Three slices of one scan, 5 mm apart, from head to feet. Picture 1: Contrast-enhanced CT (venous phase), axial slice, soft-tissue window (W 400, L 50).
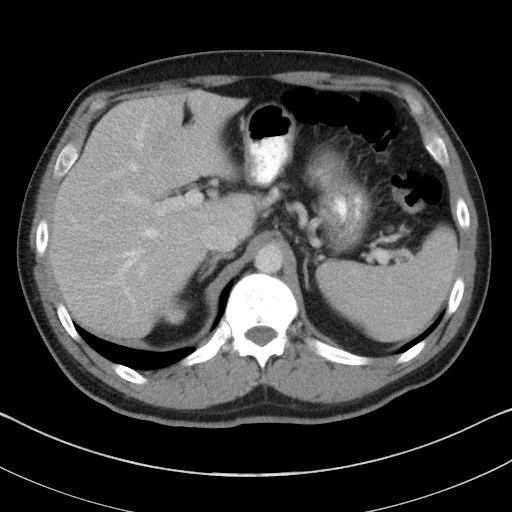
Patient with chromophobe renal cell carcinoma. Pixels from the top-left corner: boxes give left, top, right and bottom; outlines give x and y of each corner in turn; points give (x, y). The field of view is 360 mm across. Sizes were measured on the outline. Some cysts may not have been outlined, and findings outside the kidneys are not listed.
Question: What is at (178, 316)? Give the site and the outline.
Answer: Right kidney, 20 × 16 mm; <outline>179 301 187 305 185 319 176 324 165 321 162 317 164 309 171 303</outline>.
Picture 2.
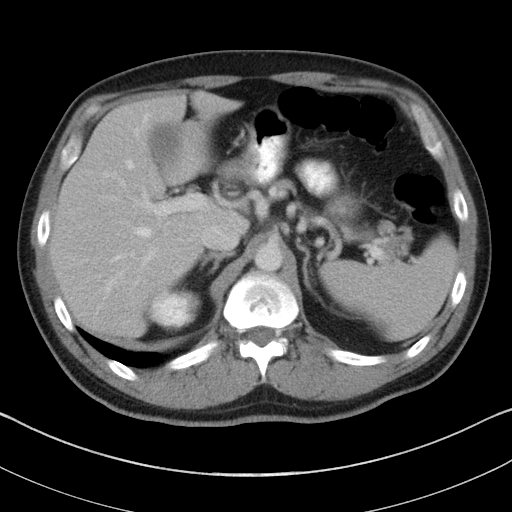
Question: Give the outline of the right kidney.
Answer: <outline>186 290 193 293 187 300 187 309 189 313 195 316 189 324 179 329 177 326 172 324 167 329 150 320 149 308 156 296 164 292</outline>, 36 × 28 mm.
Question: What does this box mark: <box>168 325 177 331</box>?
Answer: Outer part of the right renal cyst (no. 1), 7 × 5 mm.
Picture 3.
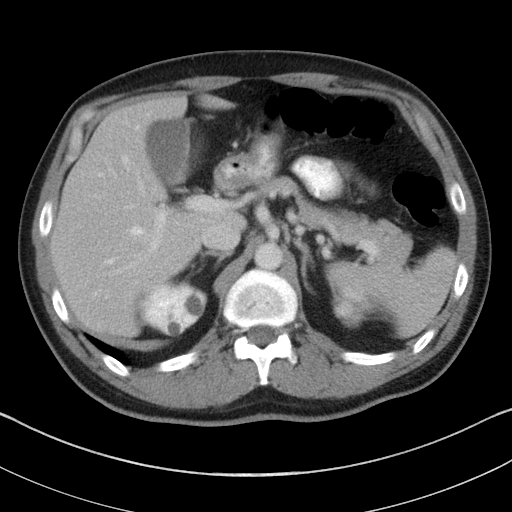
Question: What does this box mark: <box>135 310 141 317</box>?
Answer: Edge of the right renal cyst (no. 2), 6 × 6 mm.
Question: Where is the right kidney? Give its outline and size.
Answer: <outline>186 282 206 295 205 305 195 293 187 296 182 303 189 315 199 317 181 333 177 321 167 323 168 335 144 325 140 318 141 302 156 286</outline>, 50 mm in long axis.
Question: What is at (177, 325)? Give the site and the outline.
Answer: Right renal cyst (no. 1), 11 mm in long axis; <outline>171 321 178 322 180 328 179 334 170 335 167 330 167 323</outline>.
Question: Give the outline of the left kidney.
Answer: <outline>347 291 361 298 362 304 366 308 364 318 361 322 354 326 348 326 343 324 334 313 333 300 334 296</outline>, 27 × 22 mm.